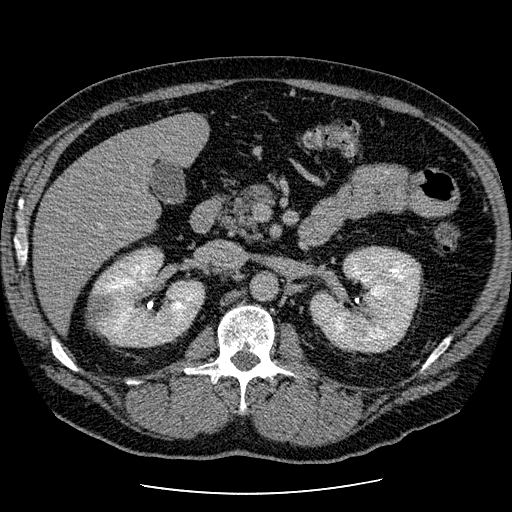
Axial slice of a delayed-phase CT, soft-tissue window.
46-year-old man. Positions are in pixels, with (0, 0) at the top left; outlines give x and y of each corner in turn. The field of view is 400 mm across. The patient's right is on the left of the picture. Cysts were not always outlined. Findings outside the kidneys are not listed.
- Edge of the cyst in the middle part of the right kidney: 3.2 × 2.3 cm; <outline>99 294 110 294 113 300 111 309 112 317 105 318 98 323 97 329 96 330 87 328 85 322 85 312 89 296</outline>
- Right kidney: 9.2 × 7.8 cm; <outline>154 245 164 254 162 267 170 264 178 266 179 269 167 279 161 290 140 300 145 304 155 297 156 310 172 282 188 278 203 284 204 300 187 330 172 342 152 347 120 347 110 344 96 331 98 323 112 317 114 299 110 293 89 296 98 276 121 255</outline>
- Left kidney: 9.6 × 8.0 cm; <outline>379 246 408 253 420 263 420 293 412 319 402 338 393 347 378 352 349 351 334 346 320 326 313 321 310 302 313 296 327 288 329 279 334 275 338 276 350 301 358 295 362 290 360 283 352 283 343 270 343 262 350 252</outline>